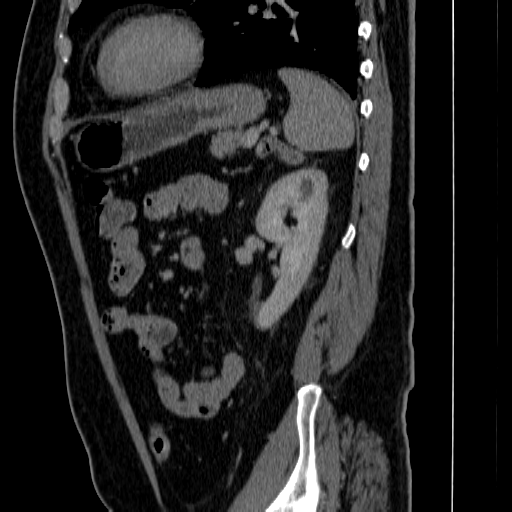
TECHNIQUE: Venous-phase CT, sagittal reformat, soft-tissue window (W 450, L 110).
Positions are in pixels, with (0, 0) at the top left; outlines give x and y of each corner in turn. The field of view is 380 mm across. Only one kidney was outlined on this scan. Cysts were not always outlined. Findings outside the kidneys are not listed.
FINDINGS: The picture shows the left kidney, averaging 115 HU; <outline>314 167 322 170 327 182 327 211 316 258 297 297 277 322 262 330 254 322 253 300 264 302 271 293 276 281 272 267 275 264 278 265 280 255 277 254 274 258 269 257 273 242 265 240 262 249 255 242 256 216 268 189 275 181 289 172</outline>.